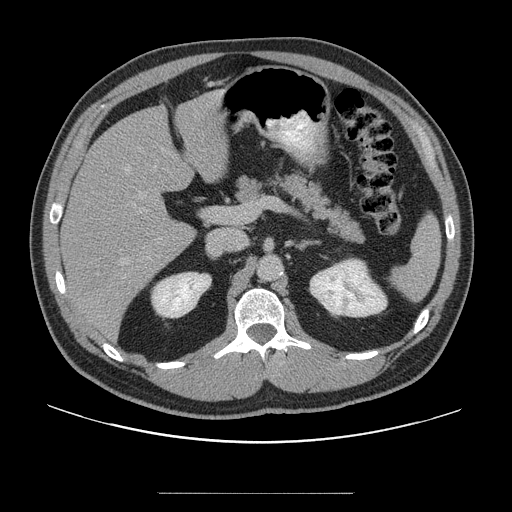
Picture 1: Axial slice of a contrast-enhanced CT, soft-tissue window.
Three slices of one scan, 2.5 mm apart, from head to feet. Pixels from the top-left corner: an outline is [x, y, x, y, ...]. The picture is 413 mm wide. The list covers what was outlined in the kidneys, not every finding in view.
The right kidney is seen (5.5 cm in long axis); outline [189, 271, 206, 272, 211, 275, 209, 288, 191, 311, 178, 318, 165, 318, 153, 311, 151, 289, 165, 276]. The left kidney is seen (6.6 cm in long axis); outline [362, 259, 372, 278, 385, 292, 388, 303, 384, 311, 363, 317, 333, 316, 312, 297, 309, 290, 310, 280, 316, 272, 340, 260].
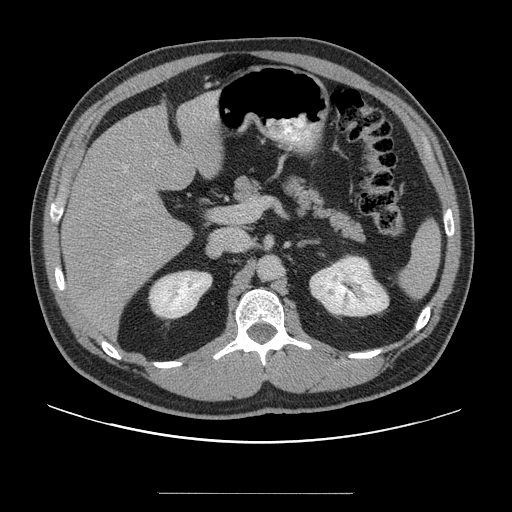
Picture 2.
Right kidney: 5.6 × 3.7 cm; outline [186, 270, 208, 272, 211, 275, 211, 286, 187, 314, 175, 319, 164, 319, 153, 313, 148, 298, 150, 288, 156, 280, 168, 273]. The left kidney is seen (6.8 × 5.2 cm); outline [347, 255, 367, 259, 375, 278, 385, 288, 389, 304, 379, 313, 360, 317, 335, 316, 312, 296, 309, 281, 315, 272].
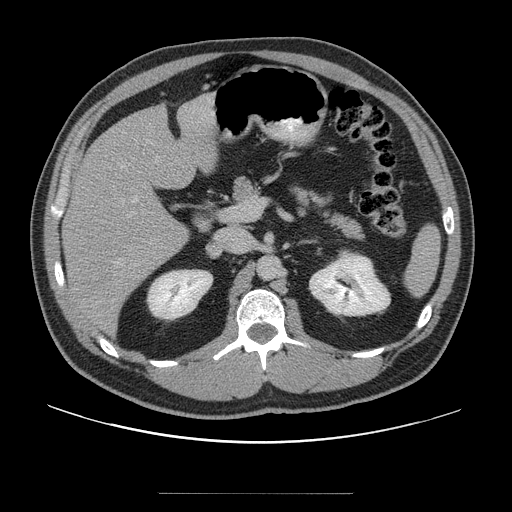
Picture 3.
The right kidney is seen (5.9 × 3.8 cm); outline [180, 269, 199, 269, 212, 273, 211, 286, 189, 313, 169, 321, 153, 316, 146, 301, 148, 289, 154, 279, 163, 273]. The outer part of the left renal mass is seen (1.6 × 1.0 cm); outline [342, 249, 349, 250, 356, 254, 355, 257, 348, 258, 343, 261, 340, 261, 338, 259, 338, 253, 339, 250]. The left kidney is seen (6.8 × 5.2 cm); outline [357, 254, 371, 260, 378, 279, 390, 293, 389, 305, 384, 311, 363, 316, 337, 316, 327, 311, 312, 296, 309, 289, 312, 273, 336, 259, 343, 262, 355, 257].